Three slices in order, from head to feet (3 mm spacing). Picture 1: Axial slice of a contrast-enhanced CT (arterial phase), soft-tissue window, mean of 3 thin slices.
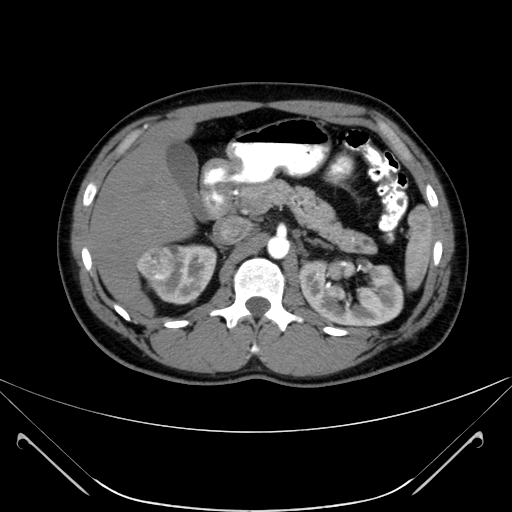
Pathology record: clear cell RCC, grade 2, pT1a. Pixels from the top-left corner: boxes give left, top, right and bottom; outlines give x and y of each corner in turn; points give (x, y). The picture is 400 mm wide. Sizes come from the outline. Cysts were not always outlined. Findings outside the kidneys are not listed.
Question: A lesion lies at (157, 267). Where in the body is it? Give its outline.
Answer: Right renal mass, 38 × 29 mm; <outline>164 246 175 248 176 250 174 252 176 258 176 266 174 273 166 280 155 282 149 288 147 288 146 280 140 274 136 267 136 261 138 256 152 247</outline>.
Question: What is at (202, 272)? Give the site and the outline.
Answer: Right kidney, 58 × 46 mm; <outline>194 244 213 248 216 253 215 267 197 299 178 304 157 297 151 286 169 278 177 267 177 249 170 246</outline>.
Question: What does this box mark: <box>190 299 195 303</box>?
Answer: Edge of the cyst in the upper pole of the right kidney (no. 1), 5 × 3 mm.
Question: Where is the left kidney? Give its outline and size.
Answer: <outline>317 260 328 264 343 262 351 264 354 268 352 275 326 279 340 284 351 296 352 304 358 302 357 288 370 285 368 275 362 271 363 265 368 262 386 266 401 288 402 306 396 317 384 323 352 325 331 322 315 311 304 297 299 276 301 267 305 262</outline>, 85 × 52 mm.
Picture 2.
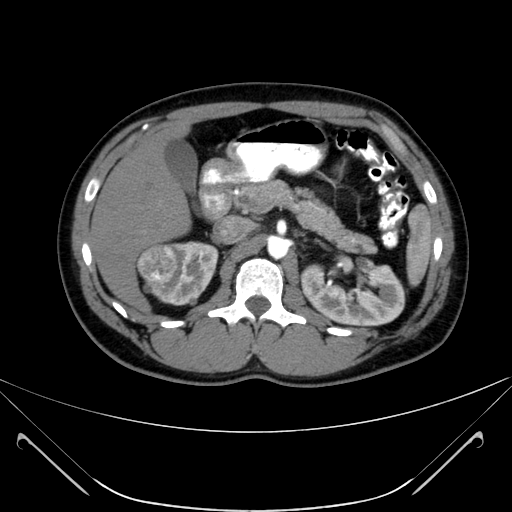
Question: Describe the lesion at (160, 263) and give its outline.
Answer: Right renal mass, 42 mm in long axis; <outline>163 244 168 245 175 252 178 268 169 281 154 285 151 292 146 293 143 290 145 281 137 270 137 259 141 252 151 247</outline>.
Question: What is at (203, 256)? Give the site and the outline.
Answer: Right kidney; <outline>193 241 214 246 218 254 215 270 198 298 190 296 187 303 176 305 161 301 151 293 153 286 169 281 179 268 176 252 165 244</outline>.
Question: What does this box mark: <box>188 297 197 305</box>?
Answer: Cyst in the upper pole of the right kidney (no. 1), 8 × 7 mm.
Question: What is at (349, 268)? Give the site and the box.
Answer: Left kidney (part 1 of 2), 8 × 5 mm; <box>343 266 352 273</box>.
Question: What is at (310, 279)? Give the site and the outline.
Answer: Left kidney (part 2 of 2), 84 × 53 mm; <outline>369 260 375 265 386 265 391 268 403 289 404 303 398 316 387 323 338 323 325 316 307 299 301 286 301 274 305 267 316 264 323 268 325 280 327 273 335 269 333 283 347 291 356 284 358 264</outline>.
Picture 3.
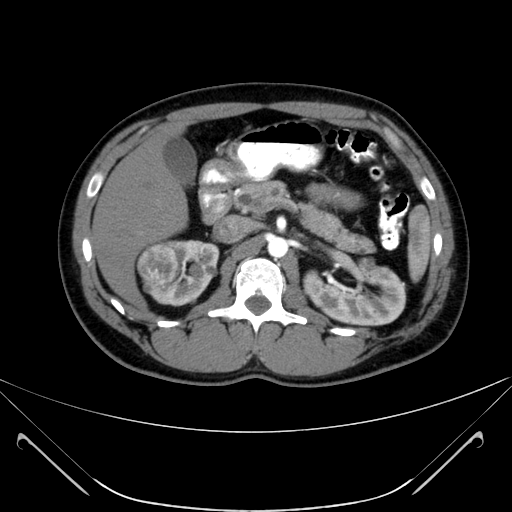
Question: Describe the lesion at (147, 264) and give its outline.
Answer: Right renal mass, 42 × 33 mm; <outline>158 243 167 244 176 254 179 264 178 270 172 280 163 285 153 287 147 293 143 290 143 281 137 271 137 259 141 252</outline>.
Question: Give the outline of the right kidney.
Answer: <outline>198 240 216 245 219 253 216 268 205 267 205 272 213 276 197 299 173 305 160 303 149 294 153 287 173 280 180 263 174 249 162 242</outline>.
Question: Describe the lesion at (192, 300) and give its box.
Answer: Cyst in the upper pole of the right kidney (no. 1), 6 × 3 mm; <box>189 299 196 303</box>.
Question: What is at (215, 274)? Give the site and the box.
Answer: Cyst in the upper pole of the right kidney (no. 2), 11 mm in long axis; <box>205 266 217 275</box>.
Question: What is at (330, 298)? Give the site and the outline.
Answer: Left kidney, 82 mm in long axis; <outline>366 258 367 265 386 267 397 276 405 293 404 306 396 319 389 323 344 323 325 314 304 291 304 276 313 270 325 282 326 276 331 276 354 288 357 282 352 272 358 262</outline>.